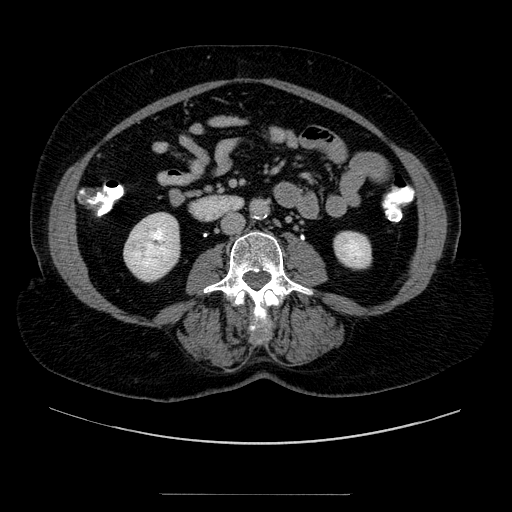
Picture 1: Axial slice of a delayed-phase CT, soft-tissue window (W 400, L 90).
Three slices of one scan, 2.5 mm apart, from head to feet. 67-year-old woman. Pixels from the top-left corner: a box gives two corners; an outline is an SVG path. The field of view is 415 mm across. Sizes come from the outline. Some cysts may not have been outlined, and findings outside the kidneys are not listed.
The picture shows the outer part of the tumor in the lower pole of the right kidney, 6 mm in long axis; box x1=130 y1=242 x2=135 y2=248. The picture shows the right kidney, 60 mm in long axis, about 180 HU; outline M157 212H166L175 217L179 225V259L164 277L152 282H144L135 278L126 266L123 258L124 244L132 227L143 217Z. The picture shows the left kidney, 38 mm in long axis, mean 175 HU; outline M342 230H352L364 233L370 242L371 246L372 260L370 266L365 269L355 270L342 266L334 253L333 248V239L335 234Z.
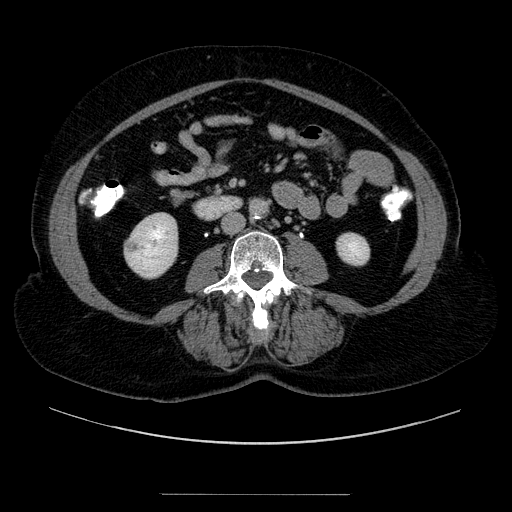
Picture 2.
The picture shows a tumor in the lower pole of the right kidney, 13 × 12 mm, about 105 HU; outline M128 238L134 239L138 243V248L135 251L128 252L123 247V242Z. The right kidney is seen (57 mm in long axis, mean 180 HU); outline M156 212H165L176 219L178 227L179 247L176 260L161 276L151 279L141 278L127 265L123 248L128 253L136 251L139 243L129 237L133 228L144 217Z. The picture shows the left kidney, 33 × 26 mm, about 170 HU; outline M350 231L358 233L365 237L370 248V256L364 266H350L341 261L337 254L335 247V241L341 233Z.
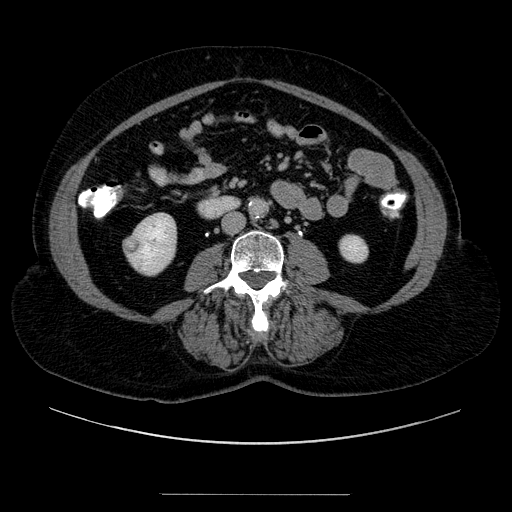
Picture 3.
The picture shows a tumor in the lower pole of the right kidney, 16 × 15 mm, averaging 105 HU; outline M131 235L137 237L140 243L138 250L134 253H125L122 248V241Z. Right kidney: 54 mm in long axis, about 175 HU; outline M163 212L173 217L176 225L175 254L163 271L154 276H145L131 267L124 253H134L140 246L138 238L131 233L144 217Z. The left kidney is seen (28 × 23 mm, mean 165 HU); outline M346 234H353L365 240L368 250L365 261L361 263H352L342 258L338 244L342 236Z.
Pathology of the tumor in the lower pole of the right kidney: clear cell RCC.